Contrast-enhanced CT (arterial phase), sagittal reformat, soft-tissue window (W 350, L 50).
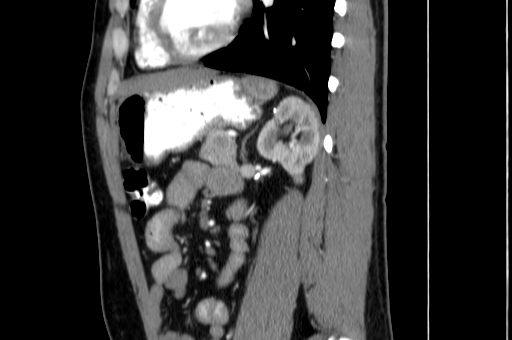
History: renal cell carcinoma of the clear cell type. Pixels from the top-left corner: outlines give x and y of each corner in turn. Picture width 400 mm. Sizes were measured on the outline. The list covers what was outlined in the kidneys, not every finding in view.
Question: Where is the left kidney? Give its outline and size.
Answer: <outline>289 96 297 96 312 106 320 124 319 149 305 165 299 182 276 162 260 155 256 145 260 130 272 118 275 107</outline>, 6.8 cm in long axis.